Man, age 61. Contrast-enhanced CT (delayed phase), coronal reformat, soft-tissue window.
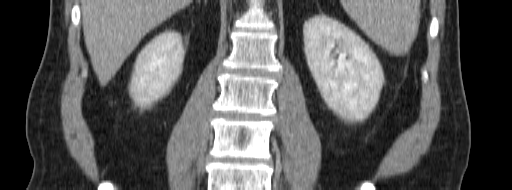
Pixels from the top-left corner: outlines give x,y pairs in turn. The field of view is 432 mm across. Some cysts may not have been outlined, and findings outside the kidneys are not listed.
- Right kidney: 7.5 × 4.0 cm; outline (175,30,182,36,185,49,178,79,169,94,150,109,141,111,132,102,128,88,135,59,147,42,158,33)
- Left kidney: 9.9 cm in long axis; outline (322,13,345,24,367,42,380,62,385,82,375,109,362,121,350,124,341,120,328,108,318,91,305,58,302,31,304,21,313,15)